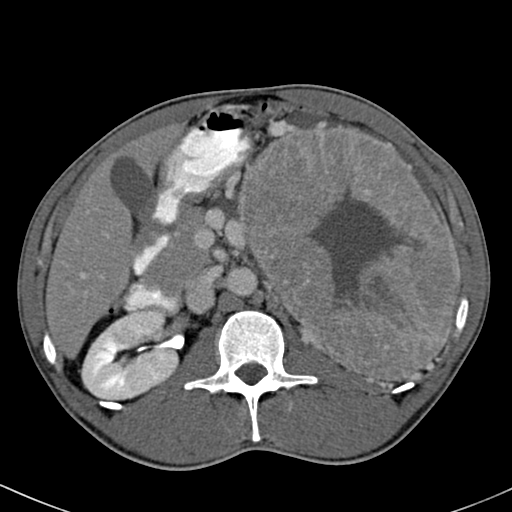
Contrast-enhanced CT, axial slice, soft-tissue window.
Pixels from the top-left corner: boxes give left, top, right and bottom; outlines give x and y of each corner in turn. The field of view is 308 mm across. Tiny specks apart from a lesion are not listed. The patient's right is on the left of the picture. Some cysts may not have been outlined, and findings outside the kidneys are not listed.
- Right kidney: 66 mm in long axis; <outline>151 309 165 315 178 356 177 367 170 377 129 399 104 399 88 392 82 383 81 369 92 340 123 315</outline>
- Region outlined for the mass in the left kidney (part 1 of 2): <outline>342 126 359 133 364 139 370 142 366 144 363 148 362 158 365 159 367 167 361 172 359 179 364 185 370 187 380 196 394 193 399 197 408 196 417 189 421 195 427 199 437 216 448 228 459 265 459 286 451 314 450 332 443 347 424 369 408 377 398 380 376 380 366 378 362 375 346 369 320 349 313 333 303 328 284 308 278 294 272 289 249 249 244 223 238 214 239 190 245 168 268 142 282 137 293 128</outline>
- Region outlined for the mass in the left kidney (part 2 of 2): <box>375 167 379 175</box>
Pathology of the mass in the left kidney: chromophobe renal cell carcinoma.